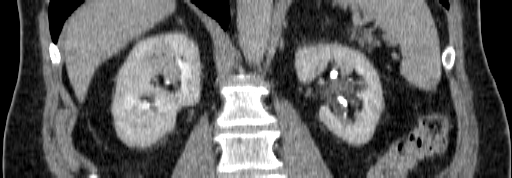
Coronal reformat of a contrast-enhanced CT (delayed phase), soft-tissue window.
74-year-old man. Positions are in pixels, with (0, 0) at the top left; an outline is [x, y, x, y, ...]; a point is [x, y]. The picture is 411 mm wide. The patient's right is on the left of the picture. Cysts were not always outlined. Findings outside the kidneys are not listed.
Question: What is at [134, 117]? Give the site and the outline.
Answer: Right kidney, 10.2 × 6.8 cm; outline [181, 31, 195, 41, 199, 50, 202, 67, 199, 99, 194, 105, 184, 105, 179, 109, 174, 130, 147, 149, 128, 146, 116, 133, 111, 115, 116, 75, 137, 41, 154, 34].
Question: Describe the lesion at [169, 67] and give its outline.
Answer: Tumor in the upper pole of the right kidney, 3.6 cm in long axis; outline [154, 41, 168, 41, 177, 53, 180, 70, 179, 77, 165, 77, 158, 74, 152, 77, 146, 74, 140, 60, 148, 44].
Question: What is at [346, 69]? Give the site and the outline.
Answer: Left kidney, 9.5 cm in long axis; outline [306, 44, 343, 44, 360, 50, 372, 62, 380, 81, 384, 104, 374, 133, 368, 142, 360, 146, 351, 146, 335, 136, 322, 123, 318, 113, 325, 101, 320, 93, 321, 88, 314, 78, 309, 83, 302, 83, 296, 74, 294, 60, 298, 47].
Pathology of the tumor in the upper pole of the right kidney: clear cell RCC.